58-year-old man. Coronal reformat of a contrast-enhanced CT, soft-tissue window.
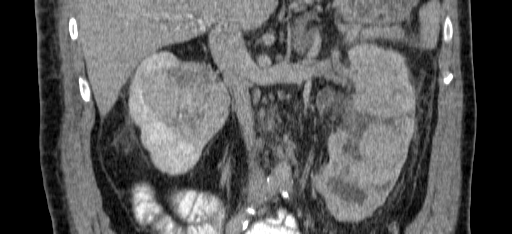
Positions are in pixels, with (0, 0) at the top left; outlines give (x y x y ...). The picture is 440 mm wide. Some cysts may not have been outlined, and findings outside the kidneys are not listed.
FINDINGS:
1. Right kidney: outline (162 51 174 54 180 60 152 69 143 77 140 89 144 104 181 140 208 142 195 166 188 172 168 175 155 167 147 150 141 144 141 131 127 110 128 88 137 66 148 56).
2. A right renal mass is seen (8.2 cm in long axis); outline (177 61 203 61 217 72 227 89 230 102 227 119 220 130 205 142 182 140 145 104 141 81 145 75).
3. Left kidney (part 1 of 2): outline (339 107 343 109 345 117 346 142 339 151 329 158 326 143 333 126 338 125 341 121 340 116 337 121 333 118 334 110).
4. The left kidney (part 2 of 2) is seen; outline (355 44 373 44 394 49 402 54 408 68 408 79 414 89 414 107 384 75 376 72 349 76 347 69 350 47).
5. A left renal cyst or adjoining cysts is seen (13.2 cm in long axis); outline (377 73 388 77 413 105 414 132 406 160 382 205 371 216 356 223 338 221 329 212 324 198 313 186 312 177 347 142 346 117 339 105 351 91 349 77).